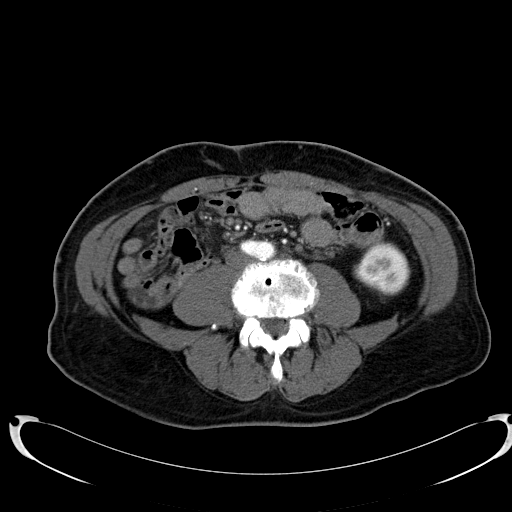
Picture 1: Arterial-phase CT, axial slice, soft-tissue window (W 400, L 90).
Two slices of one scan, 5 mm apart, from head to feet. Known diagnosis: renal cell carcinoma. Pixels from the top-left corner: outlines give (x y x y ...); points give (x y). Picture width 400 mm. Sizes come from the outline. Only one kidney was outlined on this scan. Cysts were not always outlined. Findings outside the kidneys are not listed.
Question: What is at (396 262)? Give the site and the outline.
Answer: Left kidney, 45 mm in long axis; outline (387 242 396 245 403 252 410 270 407 285 402 291 389 296 371 289 353 274 354 265 364 252 375 245).
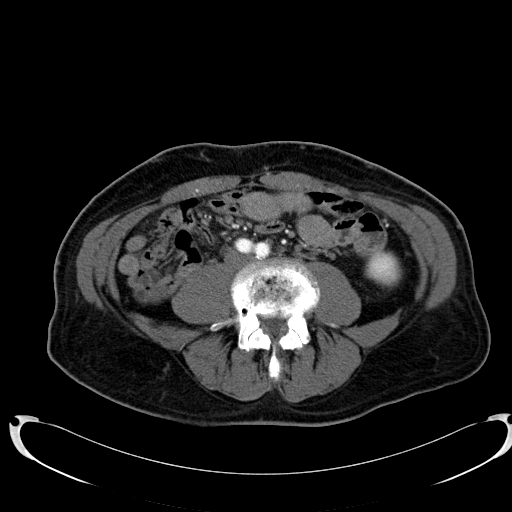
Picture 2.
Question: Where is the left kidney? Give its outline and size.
Answer: Outline (385 250 395 252 400 262 403 272 396 286 389 289 374 283 364 274 364 266 366 260 374 253), 32 × 29 mm.